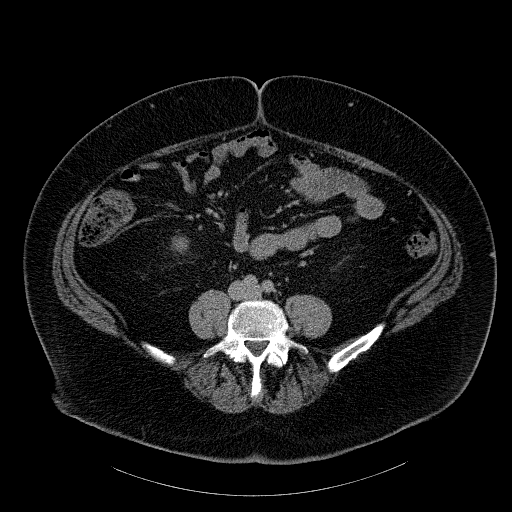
TECHNIQUE: Delayed-phase CT, axial slice, soft-tissue window.
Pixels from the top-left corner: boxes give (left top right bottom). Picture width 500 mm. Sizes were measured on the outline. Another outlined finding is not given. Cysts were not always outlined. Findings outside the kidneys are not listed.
FINDINGS: Right kidney: 20 mm in long axis; box (171 236 189 253).